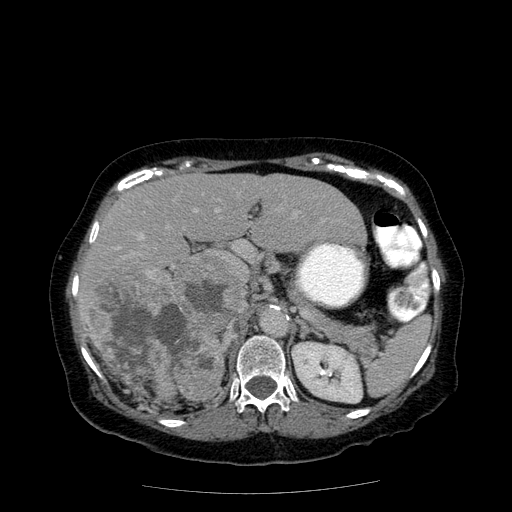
Picture 1: Delayed-phase CT, axial slice, soft-tissue window (W 400, L 90).
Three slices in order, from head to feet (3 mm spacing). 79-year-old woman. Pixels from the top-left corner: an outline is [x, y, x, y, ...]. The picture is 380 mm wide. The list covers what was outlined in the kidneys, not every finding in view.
Mass in the right kidney: 12.1 × 10.4 cm, about 85 HU; outline [208, 251, 221, 254, 245, 281, 247, 305, 241, 316, 244, 322, 224, 353, 224, 372, 219, 388, 212, 397, 202, 401, 186, 399, 179, 394, 171, 402, 161, 401, 157, 398, 150, 381, 123, 373, 108, 361, 93, 338, 90, 310, 98, 292, 125, 277, 137, 278, 157, 269, 172, 271, 184, 259]. The left kidney is seen (6.4 × 4.1 cm, averaging 175 HU); outline [313, 342, 337, 346, 351, 354, 358, 365, 362, 384, 360, 400, 353, 403, 335, 401, 311, 394, 296, 375, 291, 354, 292, 348, 299, 343].
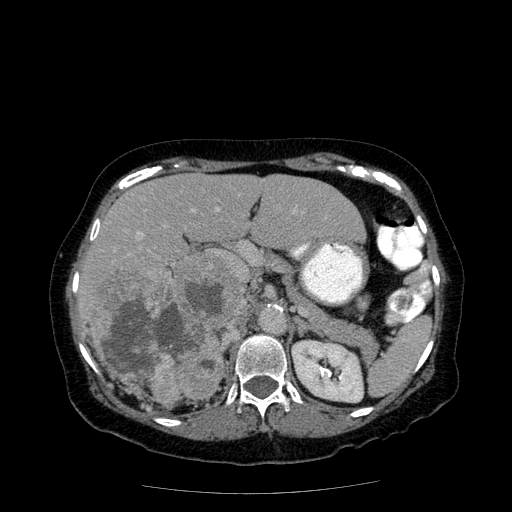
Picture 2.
A mass in the right kidney is seen (12.1 × 10.4 cm, mean 85 HU); outline [211, 252, 223, 258, 245, 284, 246, 306, 239, 318, 237, 331, 222, 354, 225, 372, 216, 390, 205, 399, 184, 397, 172, 405, 165, 406, 155, 401, 147, 385, 127, 380, 106, 364, 94, 345, 89, 315, 98, 293, 106, 285, 124, 277, 138, 277, 160, 267, 172, 269, 177, 262, 192, 254]. The picture shows the left kidney, 6.5 × 4.2 cm, averaging 175 HU; outline [310, 340, 339, 345, 355, 354, 363, 382, 362, 398, 356, 402, 325, 399, 311, 393, 296, 375, 291, 353, 292, 346, 300, 341].
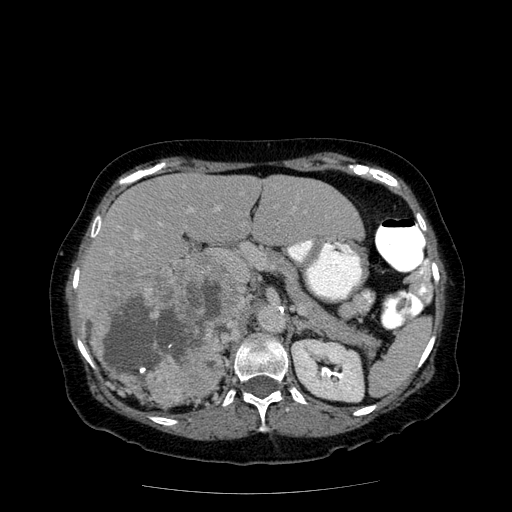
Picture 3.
A mass in the right kidney is seen (12.2 cm in long axis, mean 80 HU); outline [204, 252, 223, 261, 237, 282, 244, 285, 245, 305, 233, 338, 222, 350, 225, 372, 216, 387, 204, 397, 188, 397, 180, 404, 163, 407, 153, 400, 148, 391, 122, 380, 105, 367, 91, 345, 92, 325, 89, 316, 98, 295, 111, 281, 140, 276, 165, 264, 174, 265, 194, 253]. The picture shows the left kidney, 6.6 × 4.3 cm, about 185 HU; outline [309, 339, 339, 344, 357, 352, 363, 374, 363, 398, 354, 402, 333, 400, 309, 392, 296, 375, 291, 353, 292, 344].
Tissue diagnosis of the mass in the right kidney: renal cell carcinoma of the clear cell type.